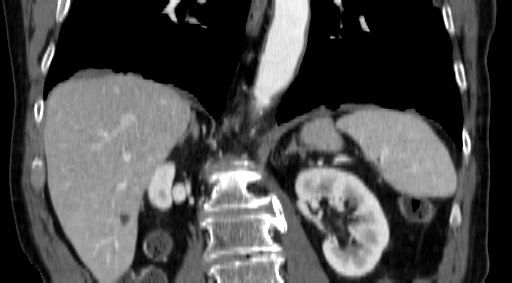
Coronal reformat of a contrast-enhanced CT, soft-tissue window (W 450, L 110).
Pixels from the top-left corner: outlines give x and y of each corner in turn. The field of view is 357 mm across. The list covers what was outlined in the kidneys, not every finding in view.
[{"finding": "right kidney", "details": "35 × 18 mm, mean 230 HU", "outline": "<outline>169 161 172 162 175 169 171 187 172 202 168 210 160 210 153 206 148 199 147 187 158 165</outline>"}, {"finding": "left kidney", "outline": "<outline>337 168 351 172 379 200 387 222 388 238 379 260 371 271 364 275 344 275 331 268 323 250 324 241 330 233 342 247 349 243 348 228 355 220 354 209 346 200 337 210 325 197 318 200 300 199 295 184 297 176 304 169</outline>"}]